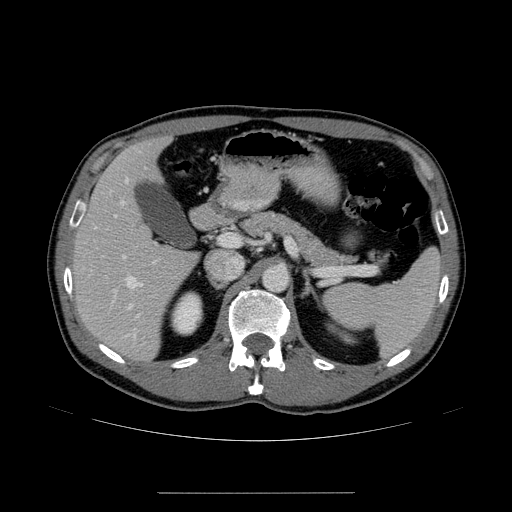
Picture 1: Axial slice of a contrast-enhanced CT, soft-tissue window.
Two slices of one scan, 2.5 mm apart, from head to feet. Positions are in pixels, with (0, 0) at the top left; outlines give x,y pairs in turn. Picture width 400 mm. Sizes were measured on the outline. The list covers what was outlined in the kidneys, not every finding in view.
- Right kidney: 3.7 cm in long axis; outline (187,291,194,291,201,297,203,304,203,318,192,334,183,336,173,331,170,323,170,315,175,303,181,294)
- Left kidney: outline (326,324,333,324,348,332,356,338,356,342,352,344,345,343,327,330)
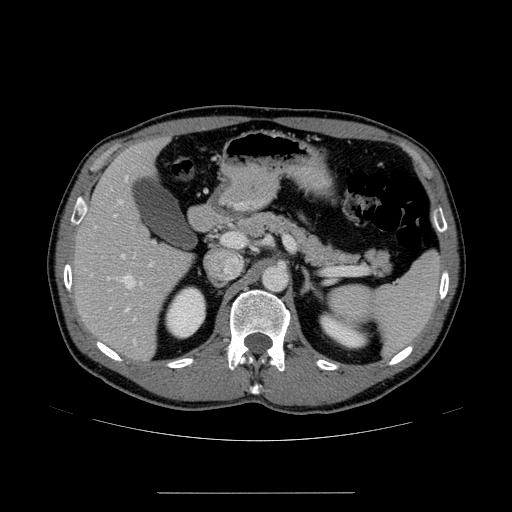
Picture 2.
- Right kidney: 4.3 × 3.1 cm; outline (194,286,204,296,204,322,192,335,179,339,167,330,164,323,165,313,169,302,181,288)
- Left kidney: outline (328,312,339,320,365,330,369,337,367,346,348,348,333,342,321,327,320,314)